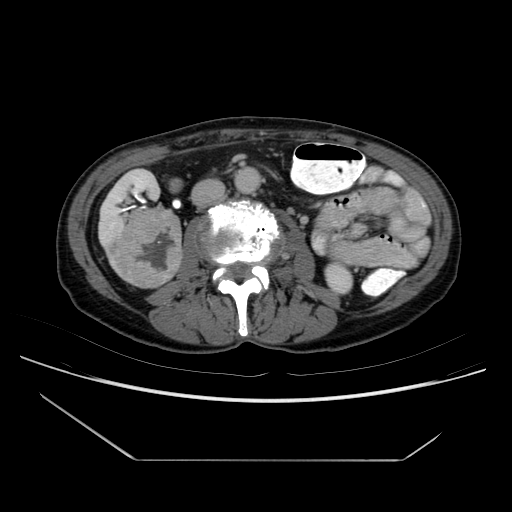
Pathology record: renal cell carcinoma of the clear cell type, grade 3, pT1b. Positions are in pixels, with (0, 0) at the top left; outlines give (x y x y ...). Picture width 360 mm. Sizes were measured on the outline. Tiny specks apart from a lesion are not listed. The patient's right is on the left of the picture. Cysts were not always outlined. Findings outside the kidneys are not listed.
| Finding | Details | Position |
|---|---|---|
| Right kidney | – | outline (133 168 144 168 156 177 160 188 159 199 164 207 154 206 156 204 151 203 149 207 136 209 120 228 112 242 111 252 119 276 111 267 98 239 99 209 102 199 119 177) |
| Mass in the right kidney | 6.0 × 4.9 cm | outline (151 207 169 209 177 216 181 230 181 260 176 272 166 282 154 288 141 288 125 282 118 274 112 255 113 242 120 228 136 209) |
| Left kidney | 2.5 cm in long axis | outline (328 263 338 263 350 271 352 276 352 285 348 292 339 293 327 285 324 271) |
Axial slice of a contrast-enhanced CT, soft-tissue window (W 450, L 110).